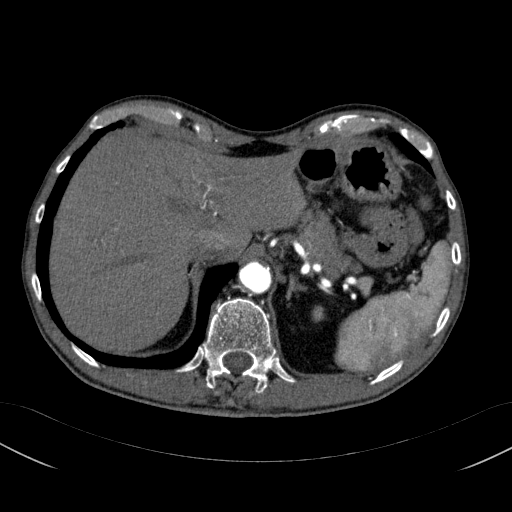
Picture 1: Axial slice of a contrast-enhanced CT (arterial phase), soft-tissue window, mean of 3 thin slices.
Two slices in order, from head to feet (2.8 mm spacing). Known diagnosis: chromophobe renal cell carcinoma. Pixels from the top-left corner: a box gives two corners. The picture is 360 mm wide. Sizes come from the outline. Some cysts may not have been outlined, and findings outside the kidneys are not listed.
The left kidney is seen (11 × 9 mm); box x1=312 y1=306 x2=323 y2=320.
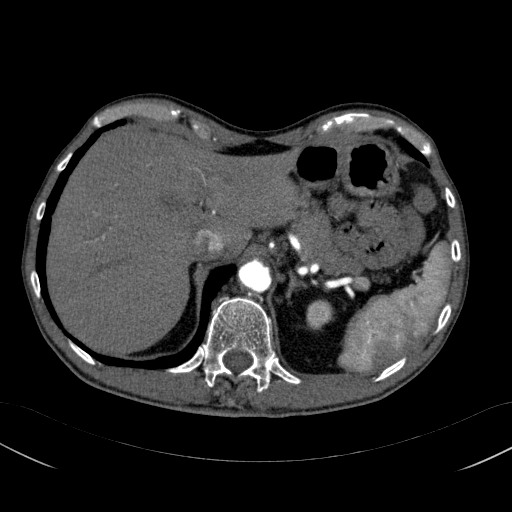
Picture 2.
Left kidney: 23 × 20 mm; box x1=306 y1=300 x2=333 y2=330.